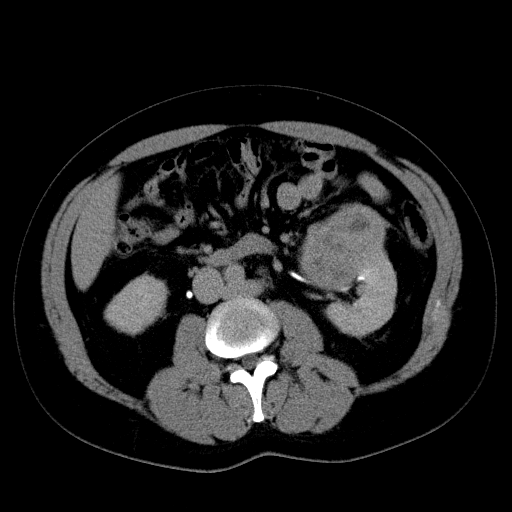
Picture 1: Contrast-enhanced CT (delayed phase), axial slice, soft-tissue window (W 300, L 70).
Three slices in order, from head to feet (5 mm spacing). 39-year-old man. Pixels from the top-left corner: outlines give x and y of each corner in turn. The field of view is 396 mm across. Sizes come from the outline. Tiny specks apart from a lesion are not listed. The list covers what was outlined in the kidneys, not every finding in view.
- Right kidney: 55 × 37 mm, mean 85 HU; <outline>147 273 164 280 169 292 165 313 142 333 130 335 119 332 104 319 104 311 112 298 136 276</outline>
- Tumor in the left kidney: 78 mm in long axis, averaging 65 HU; <outline>359 203 376 210 385 221 385 251 377 263 343 289 324 289 307 283 299 268 299 256 308 225 326 218 344 204</outline>
- Left kidney: averaging 90 HU; <outline>386 252 397 279 395 307 392 316 381 327 361 337 340 332 324 313 323 310 330 300 317 299 317 295 324 293 315 287 337 291 346 289 353 284 359 275 373 267</outline>
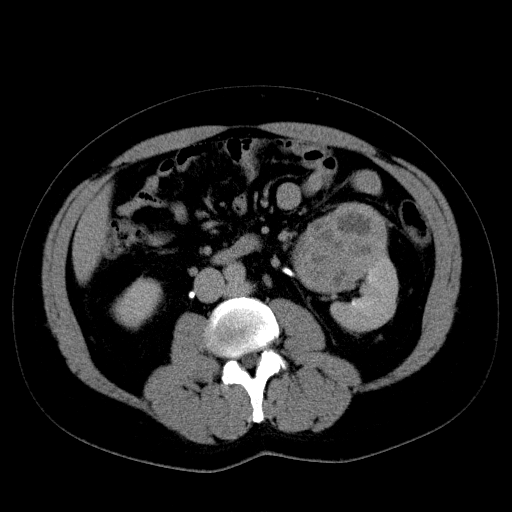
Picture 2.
- Right kidney: 46 mm in long axis, about 75 HU; <outline>142 276 150 277 160 283 163 299 156 312 139 329 129 329 114 319 111 312 112 304 137 278</outline>
- Tumor in the left kidney: 82 × 59 mm, averaging 60 HU; <outline>349 202 370 206 385 217 387 255 358 279 353 288 321 293 304 286 291 259 295 245 308 223 338 205</outline>
- Left kidney: averaging 90 HU; <outline>388 255 396 270 399 285 393 317 367 332 352 333 344 330 330 313 331 301 323 300 322 294 337 293 338 299 345 302 359 296 358 287 352 289 358 279</outline>
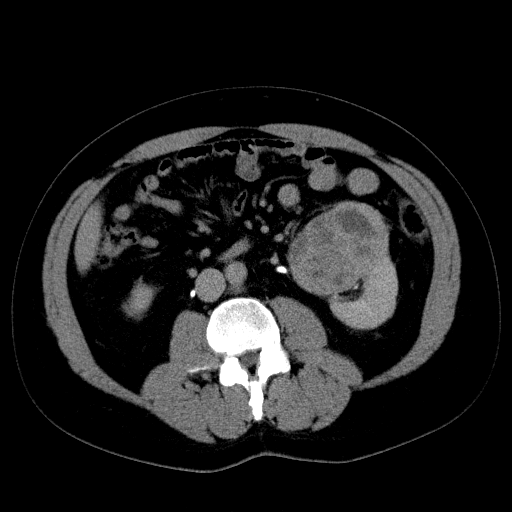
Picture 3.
- Right kidney: averaging 50 HU; <outline>140 280 147 284 151 285 155 287 157 290 151 304 143 313 143 317 138 319 127 316 123 310 122 305 129 297 130 293 136 282</outline>
- Tumor in the left kidney: 85 mm in long axis, mean 55 HU; <outline>336 203 365 203 382 214 389 227 389 256 387 261 349 290 322 297 306 291 293 278 287 260 291 240 310 219</outline>
- Left kidney: mean 85 HU; <outline>390 257 395 265 398 280 398 293 393 315 371 329 357 330 344 325 333 315 323 297 340 293 348 296 359 292 359 289 350 290 359 281 377 271</outline>
The tumor in the left kidney proved to be clear cell renal cell carcinoma.